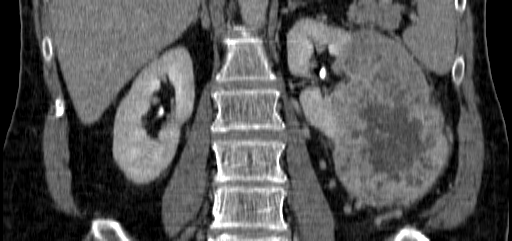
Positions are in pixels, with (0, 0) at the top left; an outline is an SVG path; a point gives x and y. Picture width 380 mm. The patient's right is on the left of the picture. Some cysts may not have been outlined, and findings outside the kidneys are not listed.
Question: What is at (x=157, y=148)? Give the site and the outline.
Answer: Right kidney, 10.8 × 5.1 cm, mean 160 HU; outline M184 47L192 62V110L180 128L174 155L165 169L146 183H135L126 178L113 157V127L117 107L141 69L169 49Z.
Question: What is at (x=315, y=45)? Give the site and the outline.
Answer: Left kidney, mean 150 HU; outline M300 18H316L331 26L344 28L350 33L348 39L341 45L337 56L340 68L347 75V81L336 85L328 97L330 130L327 137L308 123L299 102L303 85L308 83L303 82L300 77L291 74L288 67L287 32Z.
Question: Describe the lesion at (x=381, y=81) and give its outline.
Answer: Tumor in the left kidney, 13.9 × 8.8 cm, about 80 HU; outline M363 26L374 28L400 41L423 71L431 89V102L441 108L445 118L444 130L451 147L446 165L428 191L410 206L403 208L369 206L347 192L334 169L333 144L329 137L331 116L328 102L334 87L339 83L348 82L347 75L339 63L340 47L348 40L351 32Z.
The tumor in the left kidney proved to be renal cell carcinoma of the clear cell type.
Coronal reformat of a delayed-phase CT, soft-tissue window (W 450, L 110).